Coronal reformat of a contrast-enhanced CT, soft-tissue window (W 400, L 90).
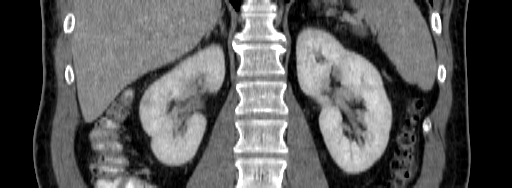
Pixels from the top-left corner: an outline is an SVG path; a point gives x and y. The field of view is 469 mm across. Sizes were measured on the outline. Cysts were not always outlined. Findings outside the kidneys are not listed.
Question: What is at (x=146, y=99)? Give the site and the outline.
Answer: Edge of the region outlined for the tumor in the middle part of the right kidney; outline M142 98H152L155 102L154 107L149 108L143 105L141 102Z.
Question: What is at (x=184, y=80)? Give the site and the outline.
Answer: Right kidney, 12.2 cm in long axis; outline M208 44H219L224 58L223 80L218 91L202 96V112L206 121L199 146L193 157L183 165H164L153 154L150 139L139 119L142 95L149 84L179 60Z.
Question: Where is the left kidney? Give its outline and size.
Answer: Outline M304 27H320L331 33L346 48L366 57L381 76L391 107L389 138L381 157L360 173H346L331 157L319 127V106L301 89L296 74V39Z, 14.4 cm in long axis.